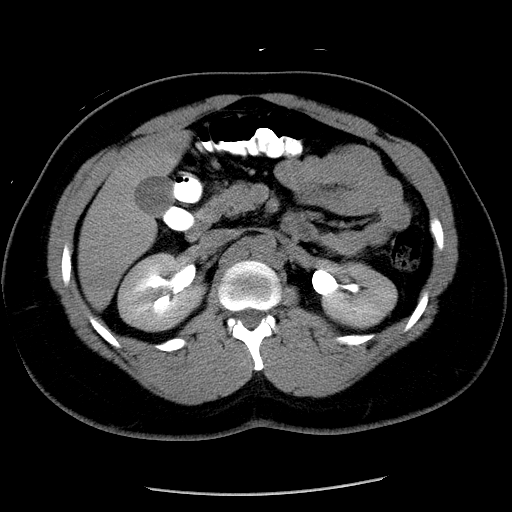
Picture 1: Contrast-enhanced CT (delayed phase), axial slice, soft-tissue window (W 300, L 70).
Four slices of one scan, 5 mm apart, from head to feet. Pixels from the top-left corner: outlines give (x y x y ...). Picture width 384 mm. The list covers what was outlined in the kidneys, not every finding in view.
The picture shows the right kidney, 6.9 × 5.7 cm; outline (170 252 180 255 190 270 205 283 206 291 200 304 178 325 166 330 149 332 129 325 120 317 117 307 117 295 121 282 129 269 141 259 155 253). Left kidney: 6.6 cm in long axis; outline (346 261 363 262 393 282 397 291 396 303 379 323 367 328 340 324 324 313 320 295 312 283 314 274 314 283 321 289 324 271 331 264).
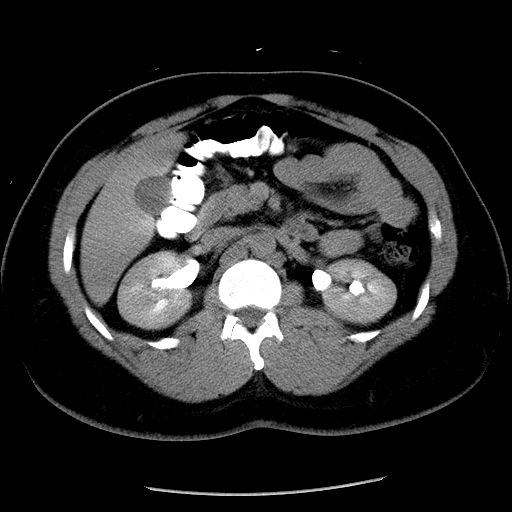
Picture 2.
The picture shows the right kidney, 6.5 cm in long axis; outline (161 250 173 250 182 254 190 272 196 275 189 287 196 292 190 309 175 323 161 329 149 330 130 324 120 316 117 306 118 289 123 276 135 262). The picture shows the left kidney, 5.9 × 4.8 cm; outline (344 258 356 258 368 262 395 285 396 298 393 307 379 320 365 325 353 324 331 315 324 307 319 290 324 285 323 271 328 264).
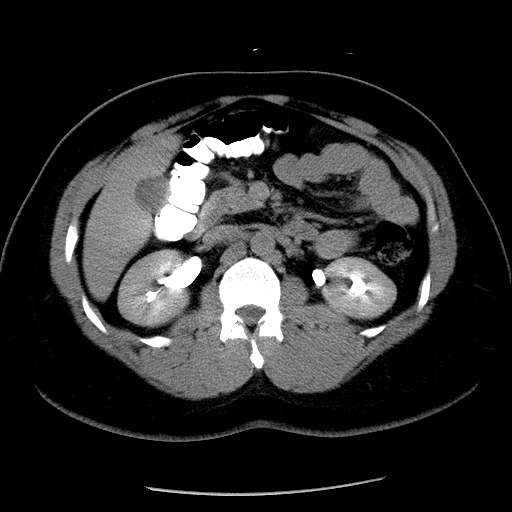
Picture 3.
Right kidney: 6.6 × 5.2 cm; outline (164 248 178 250 186 259 190 275 195 277 188 287 189 302 185 309 171 321 155 327 137 325 124 318 117 306 120 283 129 268 154 251). The left kidney is seen (5.9 × 4.5 cm); outline (346 256 360 257 371 262 394 283 396 297 383 314 370 319 353 318 334 311 326 304 321 292 328 280 324 279 323 270 329 262).
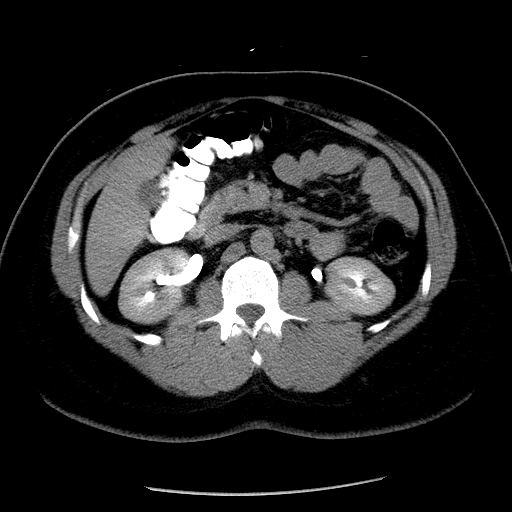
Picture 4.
Right kidney: 6.8 cm in long axis; outline (165 247 184 249 189 256 188 272 195 277 186 288 183 305 166 319 152 324 135 322 123 317 118 306 119 289 132 263 148 253). Left kidney: 5.7 cm in long axis; outline (344 256 369 260 391 280 395 289 394 297 390 305 372 315 356 315 342 310 324 293 326 266).